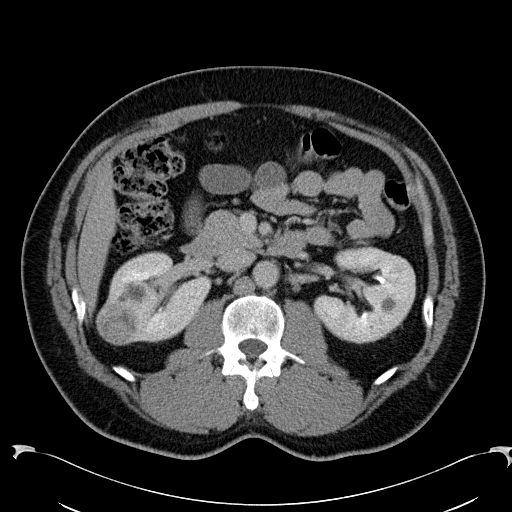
Picture 1: Contrast-enhanced CT, axial slice, soft-tissue window (W 350, L 50).
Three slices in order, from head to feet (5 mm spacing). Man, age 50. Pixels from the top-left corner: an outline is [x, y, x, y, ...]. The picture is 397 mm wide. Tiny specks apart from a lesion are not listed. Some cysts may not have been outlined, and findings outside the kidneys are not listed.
| Finding | Details | Position |
|---|---|---|
| Right renal mass | 5.2 × 3.6 cm, mean 60 HU | outline [128, 283, 140, 284, 144, 287, 145, 295, 137, 306, 144, 321, 137, 336, 124, 344, 115, 344, 105, 340, 98, 333, 96, 325, 98, 312, 106, 300, 116, 298, 125, 291] |
| Right kidney | – | outline [145, 252, 164, 252, 174, 263, 179, 263, 192, 274, 178, 281, 204, 276, 211, 283, 203, 303, 189, 325, 175, 336, 156, 342, 133, 341, 145, 322, 138, 306, 146, 296, 143, 285, 131, 282, 116, 298, 106, 300, 114, 273, 125, 262] |
| Left kidney | 8.5 cm in long axis, averaging 120 HU | outline [373, 247, 398, 255, 409, 262, 415, 275, 413, 302, 400, 324, 386, 336, 362, 343, 340, 339, 330, 333, 314, 314, 313, 302, 323, 294, 346, 301, 346, 295, 330, 291, 328, 288, 335, 282, 343, 288, 338, 274, 333, 275, 338, 269, 335, 255, 347, 249] |
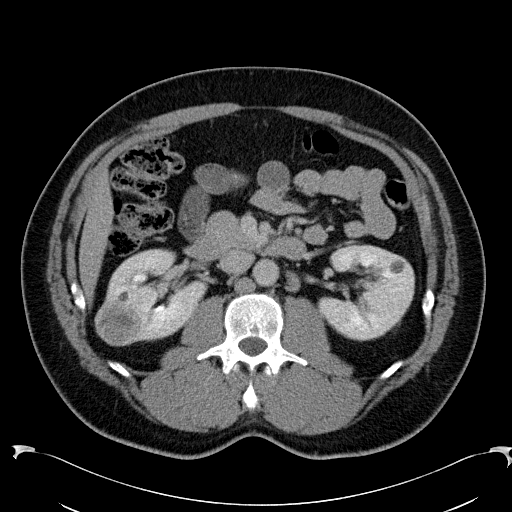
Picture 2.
| Finding | Details | Position |
|---|---|---|
| Right renal mass | 4.4 cm in long axis, about 60 HU | outline [126, 291, 129, 299, 143, 312, 145, 321, 138, 338, 124, 345, 113, 345, 98, 335, 94, 319, 104, 300, 115, 299, 120, 292] |
| Right kidney | – | outline [150, 249, 165, 249, 175, 252, 175, 263, 181, 264, 185, 268, 183, 275, 187, 278, 187, 282, 203, 281, 206, 284, 205, 292, 190, 318, 177, 331, 160, 339, 134, 341, 144, 325, 146, 317, 129, 298, 126, 290, 120, 292, 115, 298, 104, 300, 111, 275, 124, 259, 134, 253] |
| Left kidney | 8.1 × 7.6 cm | outline [341, 247, 378, 247, 403, 257, 413, 270, 414, 291, 409, 306, 396, 326, 377, 338, 346, 338, 327, 324, 317, 309, 317, 303, 322, 297, 344, 298, 340, 291, 326, 287, 327, 281, 349, 284, 365, 277, 346, 271, 329, 277, 330, 256] |
| Left renal cyst | 1.3 × 1.0 cm, averaging 25 HU | outline [396, 260, 403, 262, 403, 268, 398, 273, 391, 272, 389, 267, 390, 263] |
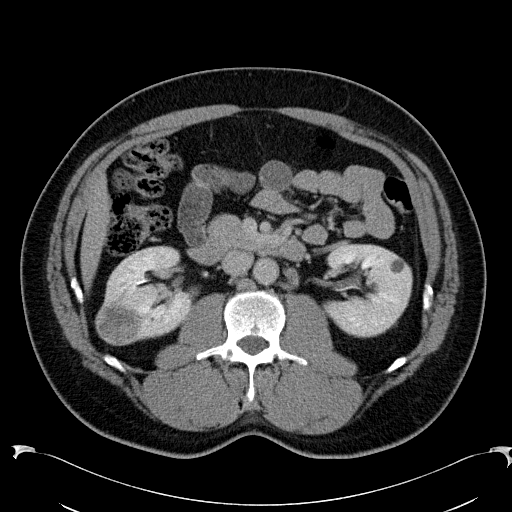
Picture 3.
| Finding | Details | Position |
|---|---|---|
| Right renal mass | 3.9 × 3.7 cm, mean 50 HU | outline [121, 297, 130, 301, 142, 312, 144, 323, 137, 339, 126, 344, 117, 345, 100, 338, 96, 329, 95, 320, 104, 302] |
| Right kidney | 7.6 × 7.0 cm | outline [155, 246, 171, 247, 180, 255, 184, 278, 182, 288, 196, 287, 197, 294, 191, 310, 179, 326, 159, 337, 138, 339, 145, 324, 143, 313, 122, 296, 104, 301, 106, 282, 114, 267, 131, 253] |
| Left kidney | 7.7 × 7.4 cm | outline [341, 244, 379, 246, 398, 254, 411, 270, 411, 293, 406, 307, 391, 328, 376, 336, 360, 338, 348, 335, 340, 330, 322, 307, 323, 302, 328, 300, 342, 301, 345, 299, 339, 292, 328, 286, 328, 281, 341, 281, 354, 273, 348, 270, 336, 277, 327, 277, 329, 267, 327, 256] |
| Left renal cyst | 1.3 × 1.1 cm, mean 10 HU | outline [395, 259, 400, 259, 404, 263, 402, 270, 398, 273, 391, 272, 390, 264] |
Tissue diagnosis of the right renal mass: renal cell carcinoma.